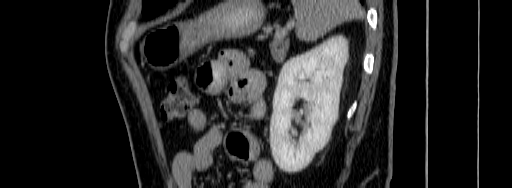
Contrast-enhanced CT, sagittal reformat, soft-tissue window.
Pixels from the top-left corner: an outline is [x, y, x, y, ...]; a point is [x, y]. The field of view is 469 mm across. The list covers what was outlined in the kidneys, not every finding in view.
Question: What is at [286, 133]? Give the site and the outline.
Answer: Left kidney, 137 × 63 mm; outline [332, 35, 343, 35, 348, 41, 348, 58, 343, 72, 338, 115, 326, 146, 316, 153, 309, 165, 295, 173, 286, 173, 274, 162, 269, 142, 269, 121, 279, 71, 283, 63, 291, 57, 306, 52].